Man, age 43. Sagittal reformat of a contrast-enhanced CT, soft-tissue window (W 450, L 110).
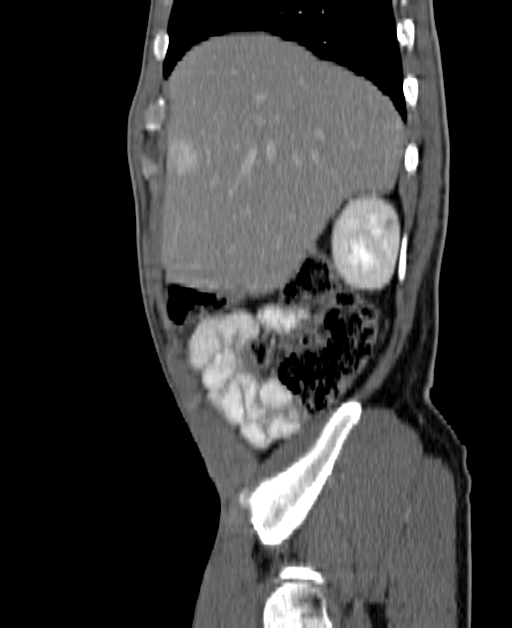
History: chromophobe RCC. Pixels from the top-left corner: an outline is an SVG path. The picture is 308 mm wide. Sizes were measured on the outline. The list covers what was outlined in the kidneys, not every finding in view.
- Right kidney: 6.1 × 4.2 cm, averaging 215 HU; outline M360 194H377L389 200L397 211L400 225L394 272L389 283L374 293H364L346 287L333 267L330 257V236L334 220L346 200Z